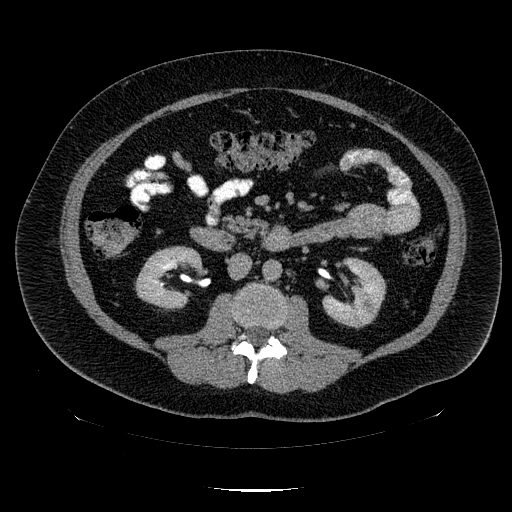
Picture 1: Axial slice of a contrast-enhanced CT, soft-tissue window (W 360, L 60).
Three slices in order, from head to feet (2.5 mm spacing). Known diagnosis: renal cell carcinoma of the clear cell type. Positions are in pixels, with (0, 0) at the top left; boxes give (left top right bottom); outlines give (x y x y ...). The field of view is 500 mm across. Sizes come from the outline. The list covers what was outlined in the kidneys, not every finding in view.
The picture shows the right kidney, 74 × 60 mm; outline (167 247 190 247 200 255 202 272 198 283 186 283 179 277 183 273 193 278 196 276 196 271 191 267 183 269 178 266 177 269 168 271 173 276 161 278 167 282 163 285 183 292 186 290 190 291 191 294 184 307 178 309 164 309 138 297 135 281 148 257). The left kidney (part 1 of 4) is seen (9 × 6 mm); box (323 282 329 291). Left kidney (part 2 of 4): 6 × 4 mm; box (328 276 333 279). The picture shows the left kidney (part 3 of 4), outline (339 272 343 273 349 281 349 284 346 287 344 286 343 280 339 275). The left kidney (part 4 of 4) is seen; outline (348 257 372 264 385 282 384 299 375 318 358 329 335 321 323 310 323 297 330 293 343 302 347 298 343 292 350 300 354 298 351 287 355 284 354 276 346 267 338 267).
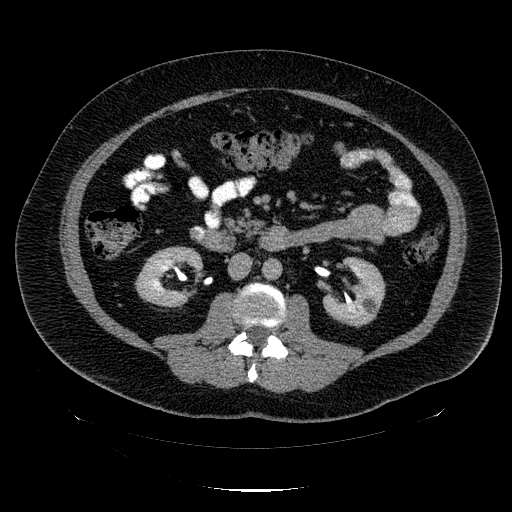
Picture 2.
Right kidney: 72 × 58 mm; outline (179 246 192 248 200 254 203 275 195 285 193 268 187 264 180 269 186 274 187 280 179 280 172 269 167 273 173 274 173 276 161 279 163 286 173 290 188 291 196 288 196 292 182 306 162 306 145 301 139 296 135 281 146 260 158 250). Left kidney: outline (346 257 357 257 374 265 385 283 385 293 375 318 358 327 333 319 323 306 323 297 327 294 323 288 325 283 329 284 333 293 341 300 344 300 344 291 355 299 353 293 346 288 342 278 346 277 353 285 357 283 355 277 349 270 337 266).
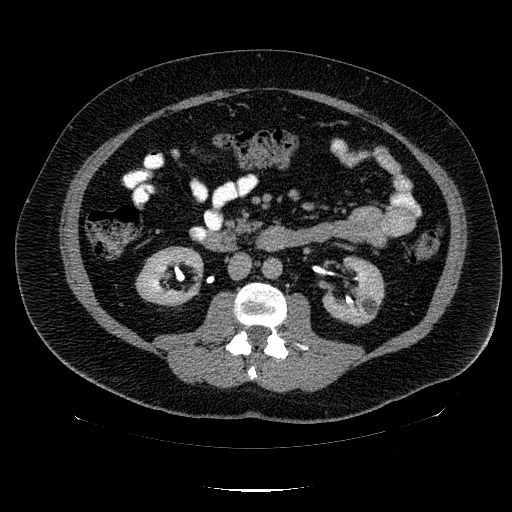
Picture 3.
The picture shows the right kidney, 72 × 57 mm; outline (168 247 186 247 200 254 203 263 198 294 176 306 161 305 142 299 135 283 146 259). The picture shows the left kidney, outline (350 256 359 257 375 265 384 283 384 296 375 317 359 326 330 316 322 301 327 291 323 288 324 282 334 286 333 294 339 299 344 298 346 293 350 292 349 288 344 286 342 277 329 275 331 271 347 277 350 285 356 286 357 282 353 278 354 272 351 273 346 269 343 271 337 267 337 264 342 264 344 257).